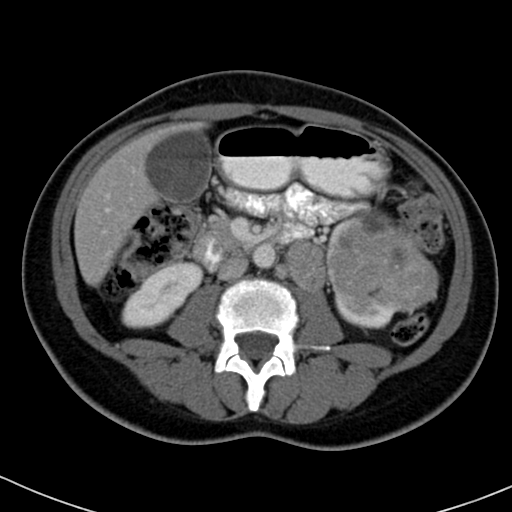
Venous-phase CT, axial slice, soft-tissue window (W 450, L 110).
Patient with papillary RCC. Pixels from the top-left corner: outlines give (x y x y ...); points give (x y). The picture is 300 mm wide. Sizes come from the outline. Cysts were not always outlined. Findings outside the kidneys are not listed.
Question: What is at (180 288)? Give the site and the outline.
Answer: Right kidney, 56 mm in long axis, averaging 195 HU; outline (179 262 191 262 200 266 202 276 199 286 163 323 154 327 133 328 121 321 121 311 130 294 153 272).
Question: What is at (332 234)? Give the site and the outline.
Answer: Left kidney (part 1 of 2); outline (341 223 336 228 333 237 329 243 331 233 335 225).
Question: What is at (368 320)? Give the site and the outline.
Answer: Left kidney (part 2 of 2), mean 185 HU; outline (334 292 353 310 396 312 389 324 382 328 358 327 340 316 336 310).
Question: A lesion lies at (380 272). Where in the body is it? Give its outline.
Answer: Mass in the left kidney, 72 mm in long axis, about 100 HU; outline (377 208 410 234 416 246 433 264 438 275 434 300 406 312 391 309 358 310 349 306 334 291 326 263 329 244 336 228 358 211).